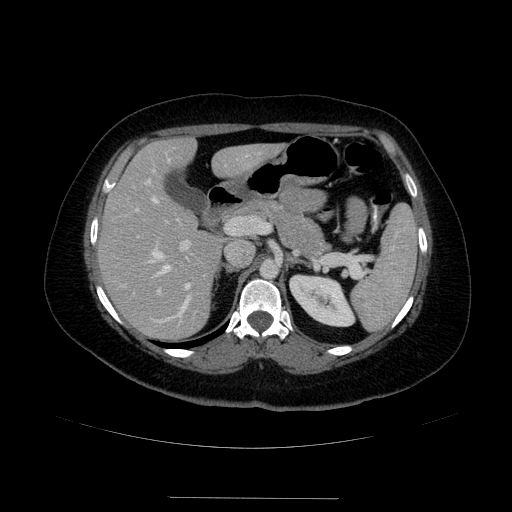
Axial slice of a contrast-enhanced CT, soft-tissue window.
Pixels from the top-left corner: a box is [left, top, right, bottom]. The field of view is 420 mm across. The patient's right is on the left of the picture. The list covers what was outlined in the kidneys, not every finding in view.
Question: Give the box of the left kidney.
Answer: Box [289, 274, 355, 326], 6.5 cm in long axis.